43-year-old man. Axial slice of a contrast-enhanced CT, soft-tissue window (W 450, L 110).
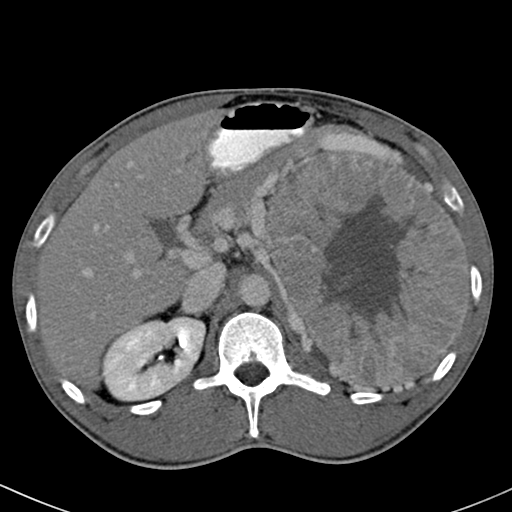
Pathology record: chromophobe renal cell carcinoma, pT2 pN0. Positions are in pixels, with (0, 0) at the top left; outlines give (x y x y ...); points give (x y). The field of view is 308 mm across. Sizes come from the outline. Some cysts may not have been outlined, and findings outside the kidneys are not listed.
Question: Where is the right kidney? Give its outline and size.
Answer: Outline (174 317 189 317 205 324 206 332 200 355 190 374 157 397 136 402 125 402 108 392 103 381 102 361 108 346 117 336 155 319 166 322), 72 mm in long axis.
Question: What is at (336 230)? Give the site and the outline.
Answer: Region outlined for the mass in the left kidney; outline (318 154 359 156 403 169 428 187 431 195 449 214 458 229 468 264 466 268 468 311 453 344 441 355 433 370 412 383 388 389 353 387 330 373 326 358 314 348 311 341 289 317 287 303 275 276 272 258 263 241 265 223 270 202 279 182 297 171 308 159).